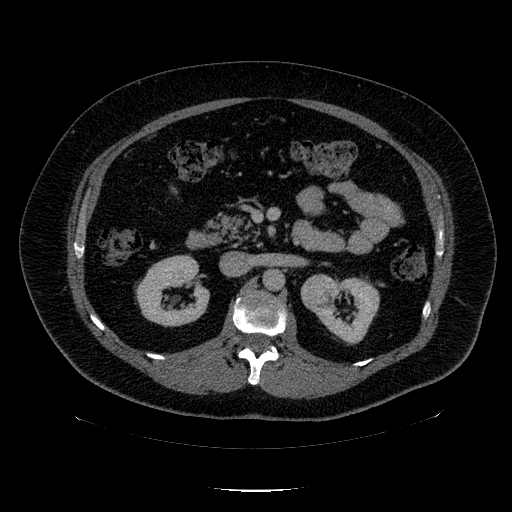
Picture 1: Contrast-enhanced CT, axial slice, soft-tissue window (W 450, L 110).
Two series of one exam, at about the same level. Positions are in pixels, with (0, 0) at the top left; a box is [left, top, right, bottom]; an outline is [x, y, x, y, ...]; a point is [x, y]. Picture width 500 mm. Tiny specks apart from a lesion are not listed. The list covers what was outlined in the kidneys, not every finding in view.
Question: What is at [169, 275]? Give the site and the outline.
Answer: Right kidney, 76 × 70 mm, about 135 HU; outline [189, 255, 198, 265, 197, 275, 202, 285, 210, 293, 206, 312, 192, 322, 179, 326, 163, 326, 145, 318, 141, 313, 136, 291, 148, 269, 165, 258].
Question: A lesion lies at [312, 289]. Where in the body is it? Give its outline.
Answer: Tumor in the upper pole of the left kidney, 38 × 34 mm, about 120 HU; outline [315, 274, 323, 274, 331, 277, 338, 290, 332, 303, 326, 308, 309, 309, 304, 306, 301, 299, 300, 291, 308, 277].
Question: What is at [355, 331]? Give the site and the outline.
Answer: Left kidney (part 1 of 2), averaging 130 HU; outline [331, 277, 338, 280, 361, 278, 372, 284, 379, 293, 379, 307, 365, 336, 354, 344, 344, 342, 330, 332, 310, 310, 326, 309, 336, 296, 339, 290].
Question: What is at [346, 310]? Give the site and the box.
Answer: Left kidney (part 2 of 2), 6 × 4 mm; box [343, 309, 348, 312].
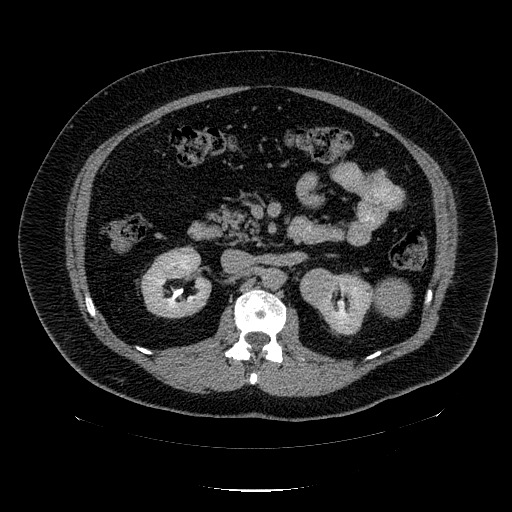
Picture 2: Contrast-enhanced CT, axial slice, soft-tissue window (W 360, L 60).
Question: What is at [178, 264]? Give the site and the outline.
Answer: Right kidney, 76 mm in long axis, averaging 115 HU; outline [177, 247, 192, 247, 200, 256, 201, 275, 210, 280, 211, 286, 206, 303, 190, 316, 178, 318, 157, 316, 148, 311, 141, 291, 141, 276, 158, 255].
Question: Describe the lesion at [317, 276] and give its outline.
Answer: Tumor in the upper pole of the left kidney, 38 × 35 mm, mean 80 HU; outline [316, 268, 321, 268, 328, 270, 334, 276, 336, 281, 336, 287, 329, 300, 317, 305, 312, 305, 303, 299, 300, 292, 300, 281, 307, 271].
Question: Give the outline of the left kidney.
Answer: Outline [333, 274, 353, 274, 372, 287, 372, 302, 359, 330, 352, 335, 333, 331, 313, 306, 325, 302, 337, 286], 63 mm in long axis, about 105 HU.
The tumor in the upper pole of the left kidney measures 120 HU on picture 1 and 80 HU on picture 2.
Tissue diagnosis of the tumor in the upper pole of the left kidney: clear cell RCC.